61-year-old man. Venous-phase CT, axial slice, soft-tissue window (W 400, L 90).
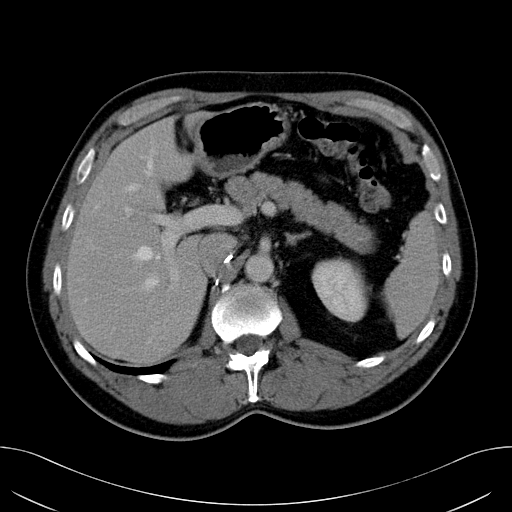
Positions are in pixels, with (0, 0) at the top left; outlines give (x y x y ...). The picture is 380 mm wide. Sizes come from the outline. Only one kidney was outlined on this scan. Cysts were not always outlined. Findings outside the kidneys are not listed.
The picture shows the left kidney, 53 mm in long axis, mean 140 HU; outline (342 258 360 267 367 288 368 300 365 313 360 319 347 321 328 312 318 297 311 279 312 271 318 262).